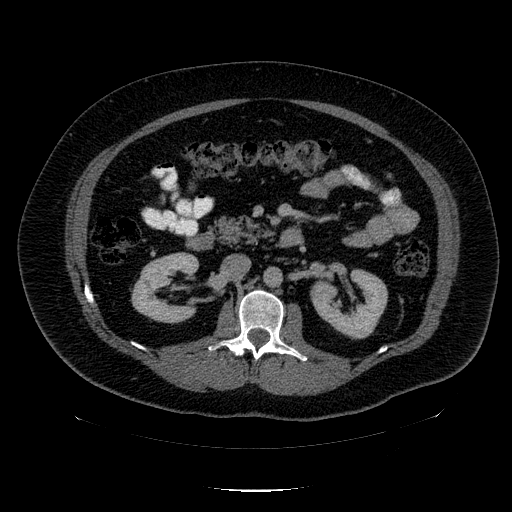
Picture 1: Axial slice of a contrast-enhanced CT, soft-tissue window (W 450, L 110).
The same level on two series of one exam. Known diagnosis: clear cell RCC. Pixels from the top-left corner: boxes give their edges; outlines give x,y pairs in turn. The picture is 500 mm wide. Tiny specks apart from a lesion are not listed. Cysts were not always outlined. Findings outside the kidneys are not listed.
The right kidney is seen (79 mm in long axis, about 135 HU); outline (183,252,192,254,198,262,193,279,187,279,184,274,178,272,171,277,168,286,161,287,155,294,159,298,175,305,185,305,190,298,193,298,196,309,193,316,183,321,172,323,159,322,138,312,132,305,131,294,143,267,152,260,169,254). A tumor in the upper pole of the left kidney is seen (28 × 23 mm, mean 115 HU); outline (317,280,324,280,331,285,336,287,336,294,326,302,320,301,311,299,310,297,310,291,311,286). Left kidney (part 1 of 2): box (left=325, top=279, right=332, bottom=285). The picture shows the left kidney (part 2 of 2), mean 130 HU; outline (353,269,365,270,375,274,385,284,388,294,385,309,369,336,360,339,352,339,334,329,317,313,311,299,326,302,336,296,335,299,339,298,342,303,340,309,343,312,348,311,351,306,354,306,355,300,350,301,340,278,341,274,346,272,356,299,363,302,361,290,350,279,350,273).
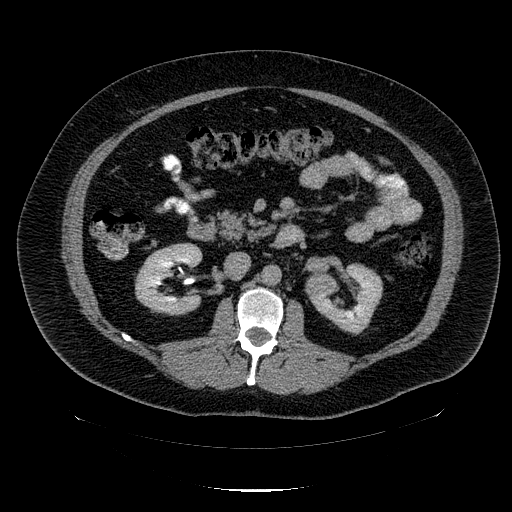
Picture 2: Contrast-enhanced CT, axial slice, soft-tissue window (W 360, L 60).
The right kidney is seen (79 mm in long axis, averaging 115 HU); outline (171,244,195,244,202,254,200,263,193,270,186,264,180,265,184,271,200,276,200,278,185,286,178,278,176,269,173,277,163,280,165,285,158,288,162,292,170,287,171,290,168,293,181,297,194,288,199,291,199,306,179,315,151,311,135,295,135,279,139,269,156,250). A tumor in the upper pole of the left kidney is seen (33 × 27 mm, about 75 HU); outline (318,270,322,270,330,274,336,280,336,288,335,292,321,299,310,299,304,290,307,277). Left kidney (part 1 of 2): box (left=335, top=284, right=339, bottom=292). Left kidney (part 2 of 2): outline (339,264,344,268,349,264,362,264,375,270,382,281,382,295,368,326,357,334,340,329,322,316,310,300,330,295,331,300,338,297,343,300,344,309,355,304,350,288,337,272,336,267).
Mean attenuation of the tumor in the upper pole of the left kidney: 115 HU on picture 1 and 75 HU on picture 2.